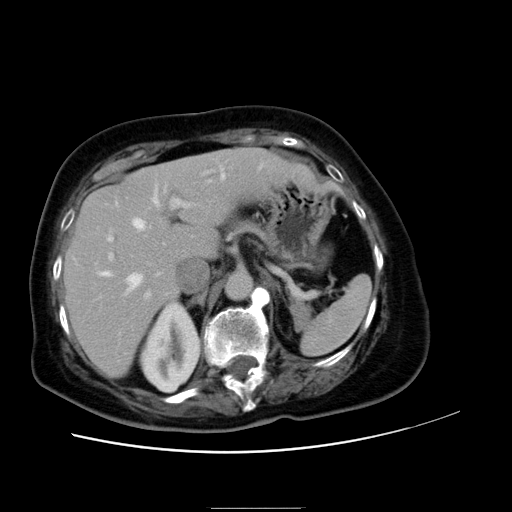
Picture 1: Venous-phase CT, axial slice, soft-tissue window.
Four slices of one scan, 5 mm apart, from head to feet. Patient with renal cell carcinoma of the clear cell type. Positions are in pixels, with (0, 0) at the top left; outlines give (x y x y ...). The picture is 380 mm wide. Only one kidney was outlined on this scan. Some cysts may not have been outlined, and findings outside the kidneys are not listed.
[{"finding": "right kidney", "details": "68 × 44 mm", "outline": "(178 302 194 323 200 352 186 382 174 391 165 392 144 376 138 358 160 311 167 304)"}]
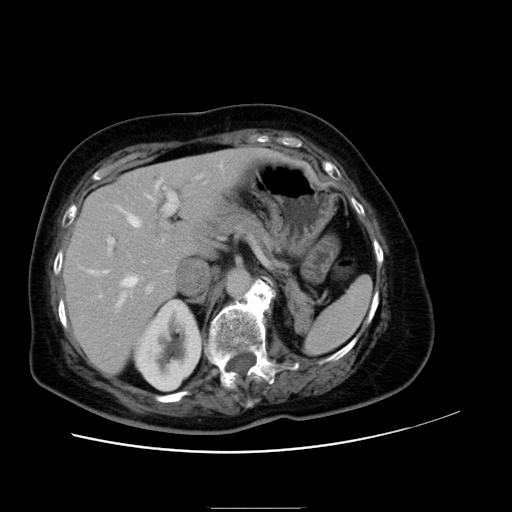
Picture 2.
[{"finding": "right kidney", "details": "70 mm in long axis", "outline": "(178 299 193 314 200 336 201 350 195 367 174 390 162 391 144 379 137 370 133 353 140 336 160 307 170 300)"}]
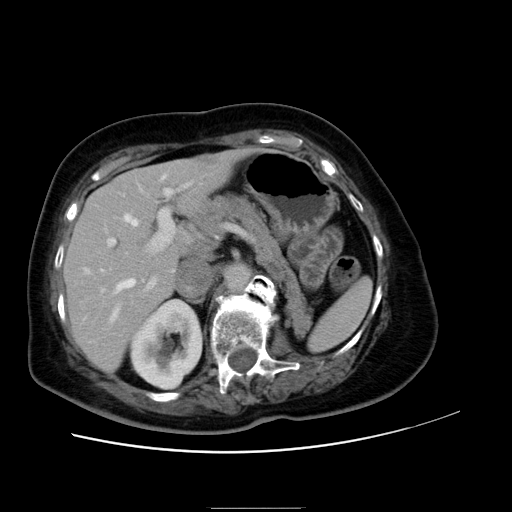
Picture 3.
[{"finding": "right kidney", "details": "69 × 53 mm", "outline": "(171 299 179 299 189 304 197 316 202 347 197 364 181 383 172 389 162 389 134 372 130 362 130 345 143 321 161 304)"}]
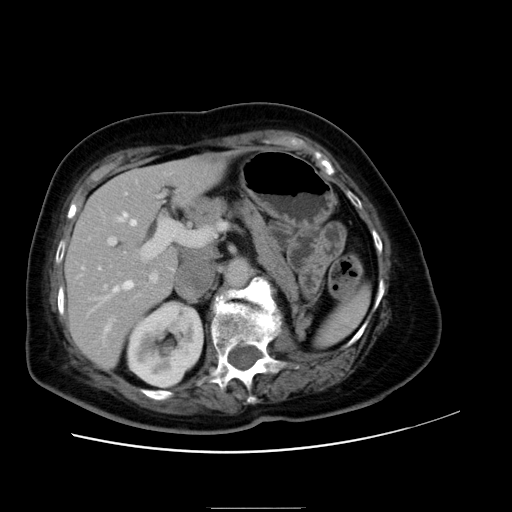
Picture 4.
[{"finding": "right kidney", "details": "67 × 52 mm", "outline": "(178 301 197 312 202 325 202 346 196 362 178 383 159 387 142 380 129 370 126 349 131 331 142 317 166 302)"}]